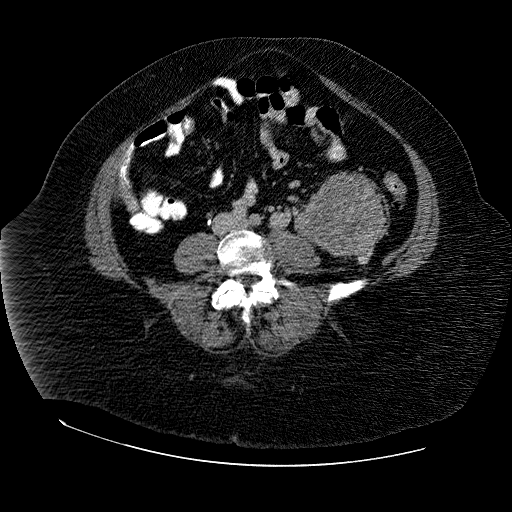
Picture 1: Delayed-phase CT, axial slice, soft-tissue window (W 400, L 90).
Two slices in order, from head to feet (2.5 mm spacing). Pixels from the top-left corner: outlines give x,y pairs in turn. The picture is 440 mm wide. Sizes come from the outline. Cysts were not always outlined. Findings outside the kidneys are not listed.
The picture shows a left renal mass, 8.2 × 7.8 cm, averaging 75 HU; outline (340,172,366,175,380,199,386,218,386,230,375,244,373,253,366,263,359,263,353,255,333,256,300,236,294,227,295,218,329,176).
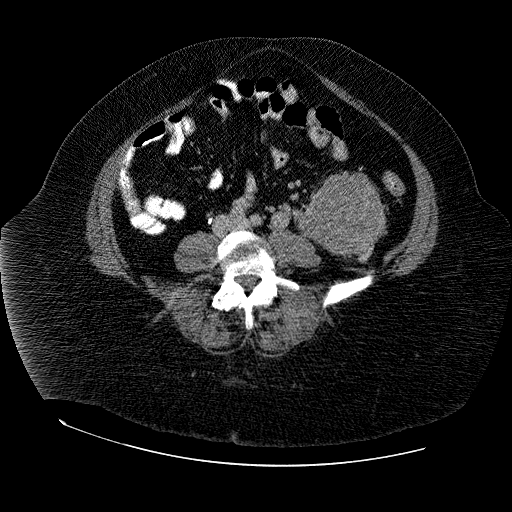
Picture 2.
The picture shows a left renal mass, 8.1 cm in long axis, about 75 HU; outline (341,173,362,173,366,175,380,198,386,220,385,231,374,243,373,250,365,262,359,261,354,254,345,256,332,254,321,245,301,235,297,228,296,220,305,210,312,195,330,175).
The left renal mass proved to be renal cell carcinoma of the clear cell type.